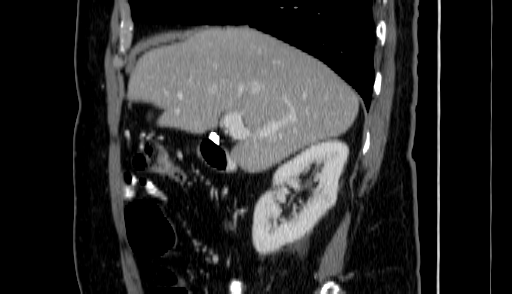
Sagittal reformat of a contrast-enhanced CT, soft-tissue window.
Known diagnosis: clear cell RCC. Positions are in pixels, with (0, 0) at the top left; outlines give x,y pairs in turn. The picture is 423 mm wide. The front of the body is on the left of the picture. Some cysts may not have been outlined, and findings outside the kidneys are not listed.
- Right kidney: outline (339,139,346,143,349,154,339,176,335,201,331,194,322,191,317,197,327,212,310,232,296,241,282,246,270,254,259,253,252,240,253,213,261,195,269,189,275,170,317,142)
- Tumor in the middle part of the right kidney: 16 × 12 mm; outline (322,191,325,194,330,194,334,198,334,204,330,208,326,208,321,205,318,199,319,194)